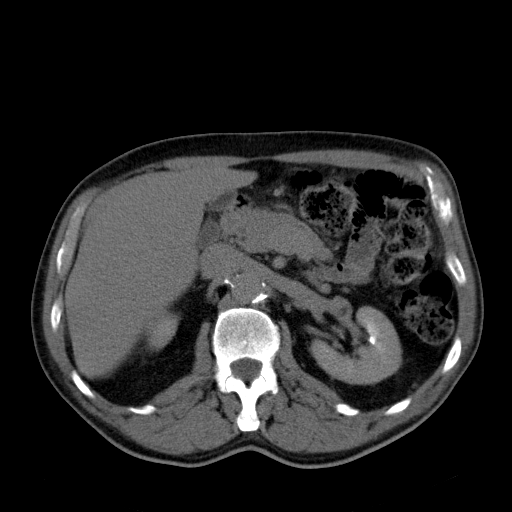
Picture 1: Axial slice of a contrast-enhanced CT (delayed phase), soft-tissue window (W 400, L 90).
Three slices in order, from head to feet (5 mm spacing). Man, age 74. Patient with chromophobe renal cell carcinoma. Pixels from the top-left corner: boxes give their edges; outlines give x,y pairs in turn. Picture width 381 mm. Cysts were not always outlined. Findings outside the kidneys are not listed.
| Finding | Details | Position |
|---|---|---|
| Right kidney | 34 × 20 mm, about 60 HU | outline (167,311,176,313,179,317,175,333,171,339,157,351,149,350,146,346,146,333,153,319) |
| Left kidney | 70 mm in long axis | outline (369,305,380,310,392,324,401,348,401,365,395,373,374,384,351,384,332,378,311,356,309,350,311,341,317,331,331,333,330,327,338,325,337,317,345,310,352,309,354,320,358,307) |
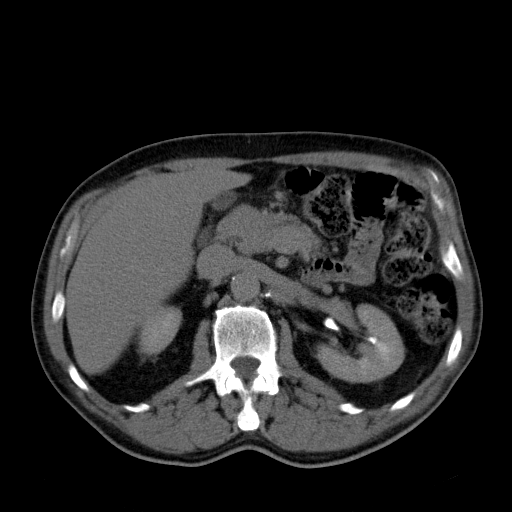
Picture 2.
| Finding | Details | Position |
|---|---|---|
| Right kidney | 46 mm in long axis, mean 80 HU | outline (161,304,178,306,181,311,181,322,171,342,153,357,141,355,137,350,137,336,147,310) |
| Left kidney | 68 mm in long axis, mean 75 HU | outline (360,303,368,303,384,310,392,320,404,347,404,358,395,372,378,381,352,383,331,376,314,357,314,349,317,343,327,342,323,334,330,334,337,337,344,349,353,353,361,338,341,325,340,334,329,329,337,323,337,317,346,310,355,309) |
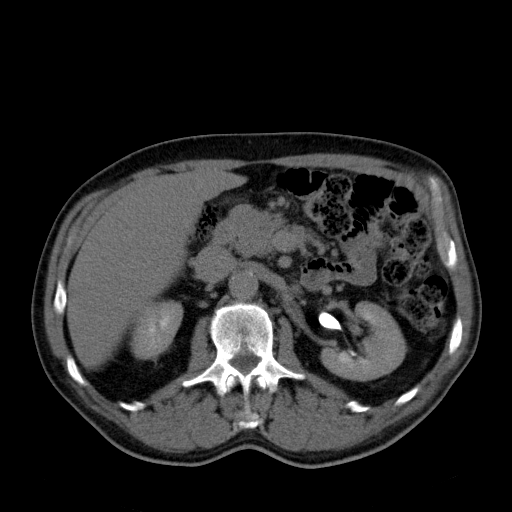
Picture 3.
| Finding | Details | Position |
|---|---|---|
| Right kidney | 54 × 34 mm, mean 85 HU | outline (163,298,179,301,183,311,182,317,169,349,153,360,137,359,132,354,129,344,130,334,135,315,144,305,153,300) |
| Left kidney (part 1 of 2) | – | box (left=330, top=320, right=342, bottom=331) |
| Left kidney (part 2 of 2) | 66 × 60 mm, about 75 HU | outline (362,300,376,303,390,312,407,349,401,364,391,373,359,381,333,374,320,361,319,356,323,348,320,342,334,339,342,349,347,347,346,340,353,350,357,350,356,343,366,335,367,328,361,326,363,335,354,338,346,324,348,319,344,312,349,308,353,309) |